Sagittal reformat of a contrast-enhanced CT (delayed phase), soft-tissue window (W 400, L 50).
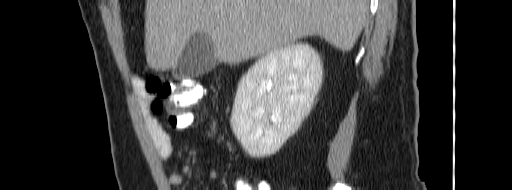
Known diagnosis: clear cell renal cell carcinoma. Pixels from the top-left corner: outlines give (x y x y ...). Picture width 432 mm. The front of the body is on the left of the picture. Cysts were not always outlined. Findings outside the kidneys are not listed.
- Right kidney: 108 mm in long axis, about 155 HU; outline (295 42 307 42 317 50 323 66 322 82 312 108 296 132 286 140 275 153 269 156 249 156 236 138 230 123 239 80 253 62 269 51 279 50)